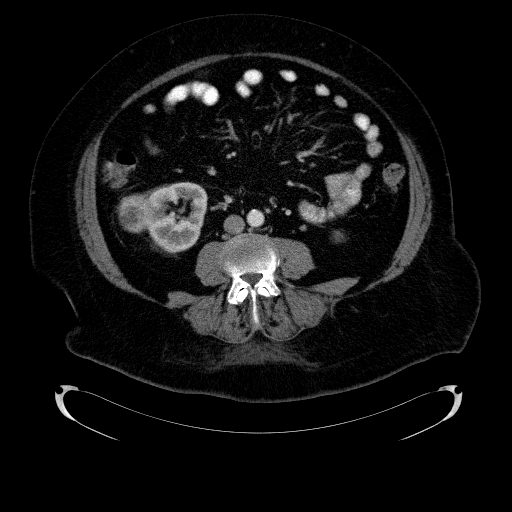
Picture 1: Contrast-enhanced CT, axial slice, soft-tissue window.
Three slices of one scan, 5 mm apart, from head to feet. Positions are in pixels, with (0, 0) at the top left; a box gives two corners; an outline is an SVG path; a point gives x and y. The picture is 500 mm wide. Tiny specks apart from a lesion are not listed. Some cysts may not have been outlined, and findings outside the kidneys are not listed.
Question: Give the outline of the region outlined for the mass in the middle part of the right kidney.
Answer: Outline M148 192L157 202L160 209L159 220L150 229L139 233L124 230L118 218L117 210L121 198L132 194Z.
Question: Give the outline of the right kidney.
Answer: Outline M179 182L197 184L206 194V210L200 234L192 246L176 253H168L154 245L148 233L161 215L157 202L149 193L156 188Z, 74 × 58 mm.
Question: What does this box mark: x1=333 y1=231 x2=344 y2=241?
Answer: Left kidney, 13 × 10 mm.
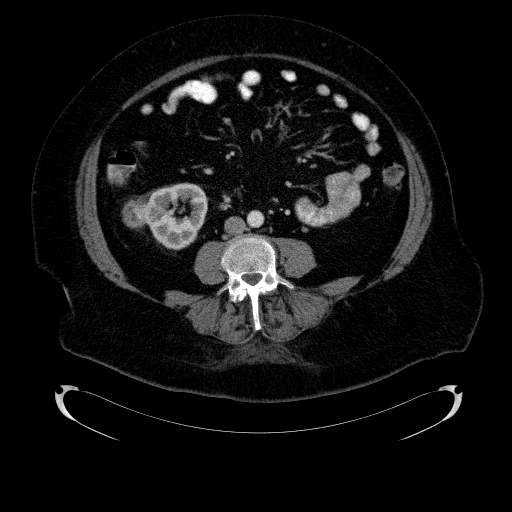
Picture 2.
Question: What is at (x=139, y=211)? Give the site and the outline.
Answer: Region outlined for the mass in the middle part of the right kidney; outline M143 195H147L148 197L149 203L156 207L157 210V215L155 219L150 223L144 224L138 229L131 228L126 226L122 220L121 212L125 203L131 199H134Z.
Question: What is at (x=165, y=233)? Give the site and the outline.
Answer: Right kidney, 69 mm in long axis; outline M174 184H195L203 190L206 198L207 207L203 223L192 243L180 249H169L157 242L148 226L158 214L156 207L149 203V195L158 188Z.
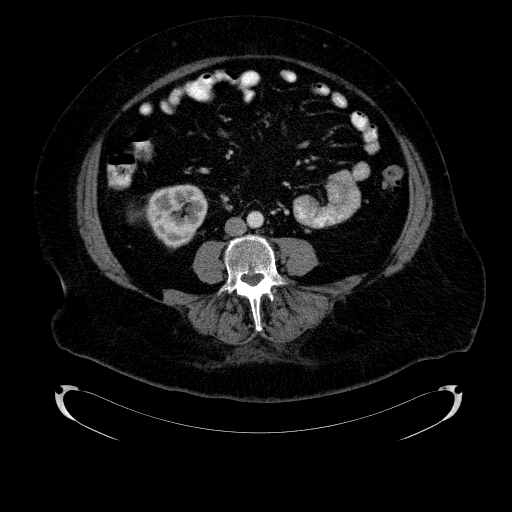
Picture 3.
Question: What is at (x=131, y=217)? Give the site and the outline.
Answer: Edge of the region outlined for the mass in the middle part of the right kidney; outline M144 207H148L149 217L148 220L139 217L131 223L128 221L127 211L131 209L139 211Z.
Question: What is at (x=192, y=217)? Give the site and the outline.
Answer: Right kidney, 66 mm in long axis; outline M190 184L202 192L207 204L206 213L193 238L187 243L172 248L154 236L148 223L150 211L145 206L151 194L158 189Z.
The mass in the middle part of the right kidney proved to be clear cell RCC.